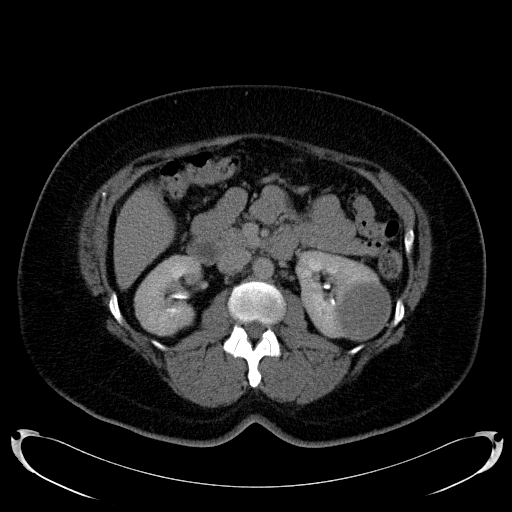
Axial slice of a contrast-enhanced CT, soft-tissue window (W 400, L 90).
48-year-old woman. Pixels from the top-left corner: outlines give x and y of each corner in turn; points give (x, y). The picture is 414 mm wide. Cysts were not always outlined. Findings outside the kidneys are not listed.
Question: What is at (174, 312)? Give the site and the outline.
Answer: Right kidney, 71 × 54 mm, about 105 HU; <outline>175 254 191 256 200 263 203 275 200 289 187 301 195 312 192 324 171 336 160 336 149 332 141 326 135 316 134 299 137 288 149 271 163 260</outline>.
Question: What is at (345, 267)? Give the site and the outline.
Answer: Left kidney, averaging 115 HU; <outline>320 250 363 263 377 275 380 283 370 280 352 283 344 290 334 308 337 321 347 338 328 338 323 335 306 312 295 271 297 258 302 251</outline>.
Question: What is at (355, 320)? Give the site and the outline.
Answer: Mass in the left kidney, 51 mm in long axis, averaging 50 HU; <outline>375 282 386 288 390 297 390 312 386 324 368 339 350 339 341 329 334 308 344 291 353 283</outline>.
Pathology of the mass in the left kidney: papillary RCC.